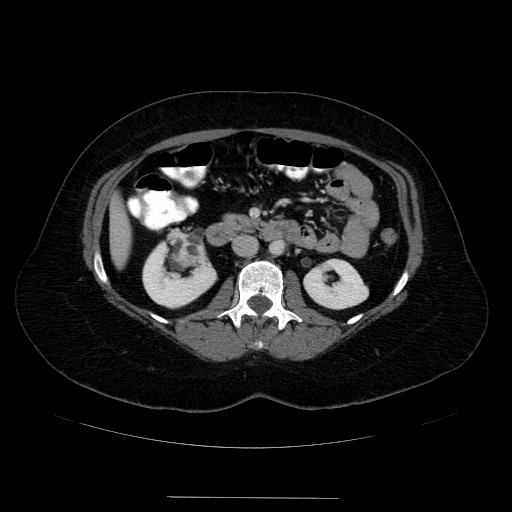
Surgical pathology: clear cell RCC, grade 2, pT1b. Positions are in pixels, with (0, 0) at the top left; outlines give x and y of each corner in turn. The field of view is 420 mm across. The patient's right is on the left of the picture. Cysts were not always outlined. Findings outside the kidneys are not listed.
FINDINGS:
1. The picture shows the right kidney, 62 × 53 mm, mean 200 HU; <outline>163 241 171 242 167 245 169 251 172 252 171 260 185 267 197 264 205 251 217 275 216 281 205 293 177 308 155 303 146 293 142 280 147 256</outline>.
2. The picture shows the region outlined for the tumor in the lower pole of the right kidney, <outline>179 232 187 235 193 233 201 239 204 254 197 264 185 266 177 264 171 260 172 233</outline>.
3. The left kidney is seen (55 × 42 mm, mean 215 HU); <outline>329 259 346 261 368 287 368 296 362 302 346 308 328 308 316 303 306 293 303 282 305 274</outline>.
Axial slice of a contrast-enhanced CT, soft-tissue window (W 450, L 110).